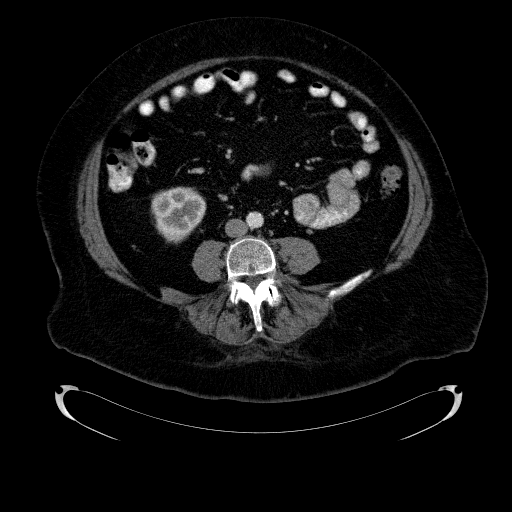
Contrast-enhanced CT, axial slice, soft-tissue window (W 400, L 90).
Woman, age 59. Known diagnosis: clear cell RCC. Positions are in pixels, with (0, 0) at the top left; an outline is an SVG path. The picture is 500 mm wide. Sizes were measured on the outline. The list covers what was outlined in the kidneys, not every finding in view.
Right kidney: 59 mm in long axis; outline M171 188H193L205 202L203 216L186 238L178 243L167 242L154 226L151 213L152 197L159 191Z.